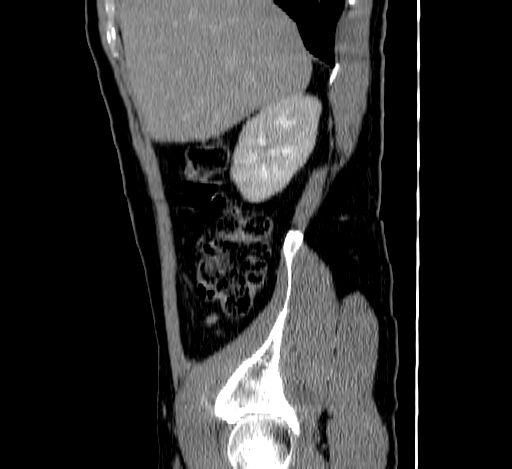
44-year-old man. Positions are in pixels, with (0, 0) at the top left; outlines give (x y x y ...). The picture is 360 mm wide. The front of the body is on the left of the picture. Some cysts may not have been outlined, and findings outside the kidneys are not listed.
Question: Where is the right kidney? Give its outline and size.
Answer: Outline (306 92 316 96 321 103 315 145 306 162 283 190 266 201 244 201 230 179 229 168 244 121 266 104 285 96), 90 × 52 mm, mean 120 HU.
Delayed-phase CT, sagittal reformat, soft-tissue window (W 300, L 70).